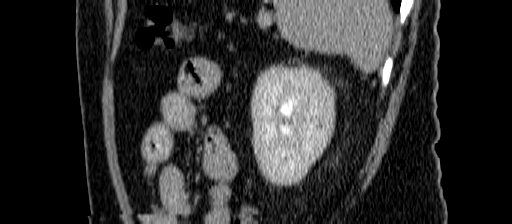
Delayed-phase CT, sagittal reformat, soft-tissue window.
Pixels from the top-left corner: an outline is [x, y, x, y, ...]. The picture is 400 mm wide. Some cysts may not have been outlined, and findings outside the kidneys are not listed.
- Left kidney: 9.8 × 6.8 cm; outline [274, 64, 294, 67, 305, 64, 314, 67, 333, 86, 335, 93, 332, 136, 319, 158, 295, 185, 276, 185, 267, 181, 258, 168, 253, 153, 252, 90, 259, 74]